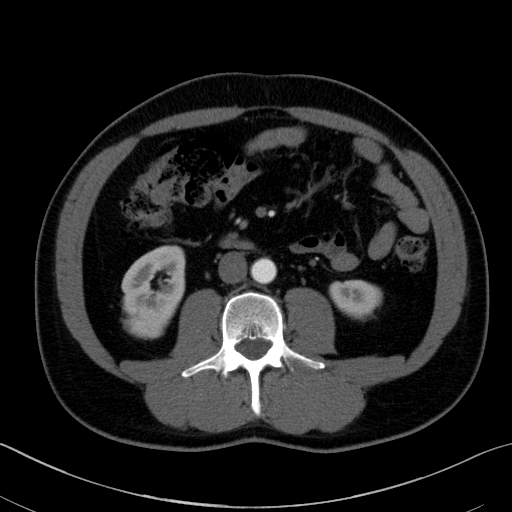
Picture 1: Contrast-enhanced CT, axial slice, soft-tissue window (W 450, L 110).
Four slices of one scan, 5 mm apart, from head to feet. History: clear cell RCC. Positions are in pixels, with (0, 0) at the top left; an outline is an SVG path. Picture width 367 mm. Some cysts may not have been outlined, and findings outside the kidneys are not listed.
FINDINGS:
1. Mass in the right kidney: 32 × 24 mm, averaging 120 HU; outline M143 306L153 309L163 317L165 323L164 331L156 338H138L123 329L121 320L124 312Z.
2. The right kidney is seen (62 × 47 mm, averaging 125 HU); outline M165 245H176L184 253L185 288L174 315L165 328L163 316L153 308L143 305L122 312L121 281L124 273L146 252Z.
3. The left kidney is seen (40 × 29 mm, about 120 HU); outline M348 279L367 281L382 290L381 305L365 319L349 317L335 307L330 297L329 288L332 282Z.
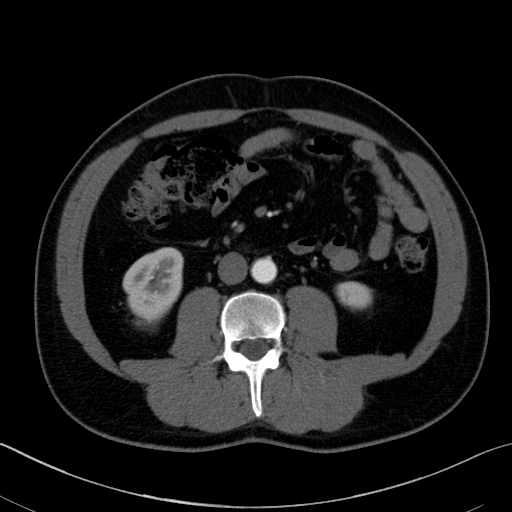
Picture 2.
FINDINGS:
1. The edge of the mass in the right kidney is seen (17 × 11 mm); outline M143 314L155 318L157 322L154 330L142 329L136 325L134 320L137 315Z.
2. The right kidney is seen (57 × 42 mm, about 125 HU); outline M162 247H173L183 258L182 287L177 299L158 322L148 314L135 316L128 307L127 294L122 288L124 273L142 255Z.
3. Left kidney: 30 × 21 mm, averaging 125 HU; outline M348 280L360 282L373 291V301L370 307L365 309H349L343 306L338 301L334 290L335 285L339 282Z.
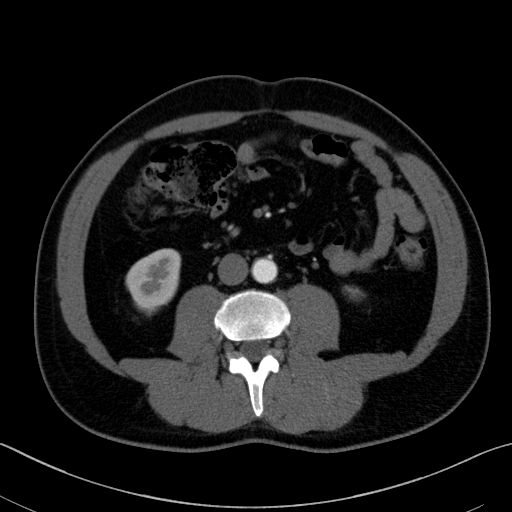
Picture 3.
FINDINGS:
1. The right kidney is seen (52 mm in long axis, averaging 125 HU); outline M172 248L180 253L181 258L178 288L166 305L155 313L146 315L134 307L124 285V278L132 265L140 257L158 249Z.
2. Left kidney: 18 mm in long axis, mean 25 HU; outline M346 285L355 286L362 290L365 295L360 300L357 301L349 299L342 292V288Z.
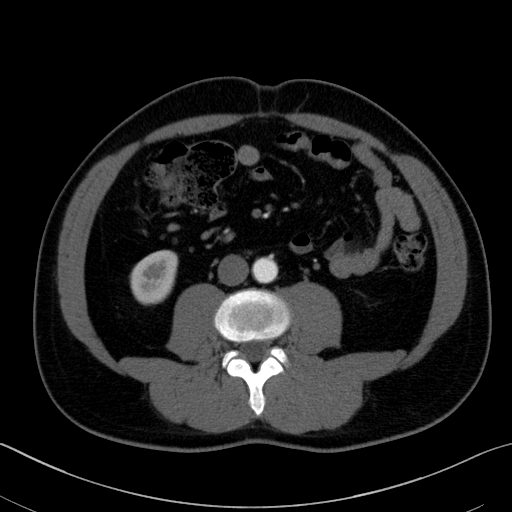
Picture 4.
FINDINGS: The right kidney is seen (45 × 33 mm, mean 130 HU); outline M164 249L176 252L178 265L171 292L162 301L153 305L139 303L130 287V274L133 266L143 256Z.